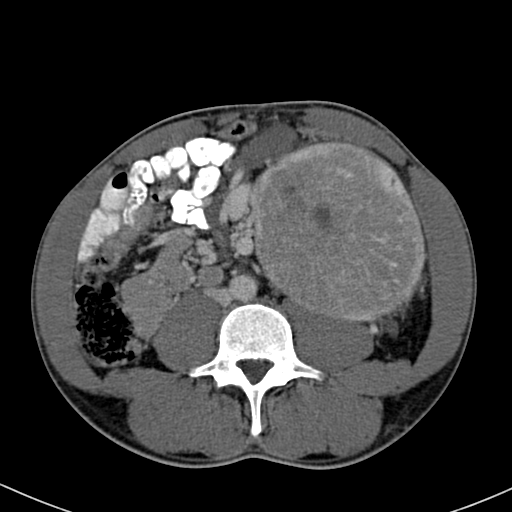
Picture 1: Contrast-enhanced CT, axial slice, soft-tissue window.
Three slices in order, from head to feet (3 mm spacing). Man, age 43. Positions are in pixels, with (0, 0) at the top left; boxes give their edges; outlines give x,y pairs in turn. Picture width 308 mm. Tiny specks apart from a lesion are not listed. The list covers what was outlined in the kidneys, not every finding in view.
FINDINGS: Region outlined for the mass in the left kidney: outline (349,143,377,154,392,169,398,186,408,194,422,232,424,262,412,297,392,313,364,321,350,321,314,313,280,291,270,281,259,262,250,217,250,199,255,183,279,159,313,144).
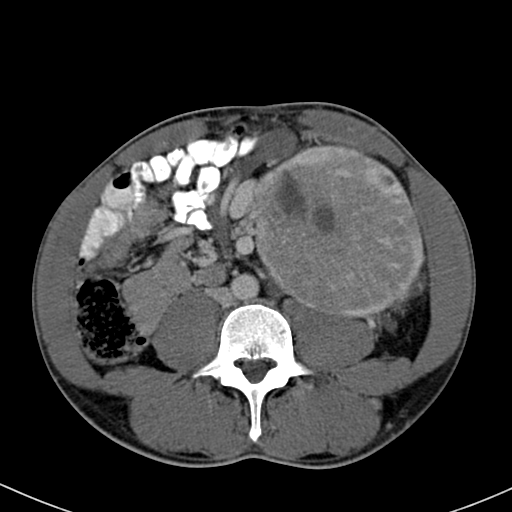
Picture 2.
FINDINGS:
1. Left kidney: box (left=292, top=154, right=298, bottom=160).
2. The picture shows the region outlined for the mass in the left kidney, outline (323,146,355,149,383,164,392,176,396,188,408,197,422,240,423,261,404,301,396,301,382,311,362,316,327,314,297,302,283,292,270,276,260,258,250,216,254,197,264,177,289,159,294,160,299,153).
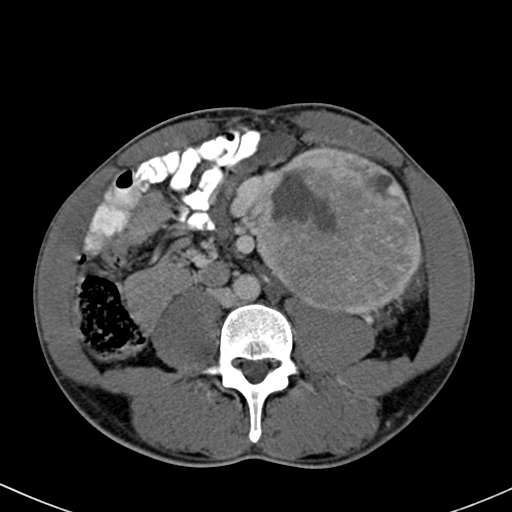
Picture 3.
FINDINGS:
1. The picture shows the left kidney (part 1 of 2), outline (314,149,321,154,316,157,305,157,297,163,288,167,289,162,299,154,313,151).
2. Left kidney (part 2 of 2): outline (391,193,400,193,402,194,404,197,402,195,397,195,395,193).
3. The picture shows the region outlined for the mass in the left kidney, outline (315,149,334,149,367,159,392,177,391,193,402,196,407,201,417,226,420,262,403,297,370,311,328,312,309,306,279,282,259,251,252,213,258,198,274,186,275,177,279,171,305,158,321,155).
IMPRESSION: Pathology of the mass in the left kidney: chromophobe renal cell carcinoma.